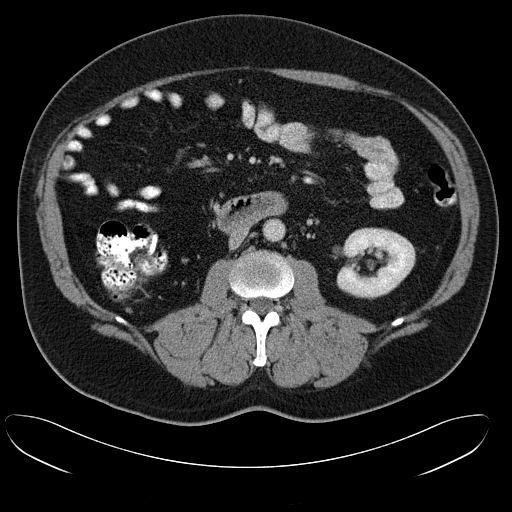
Picture 1: Axial slice of a contrast-enhanced CT (venous phase), soft-tissue window (W 400, L 50).
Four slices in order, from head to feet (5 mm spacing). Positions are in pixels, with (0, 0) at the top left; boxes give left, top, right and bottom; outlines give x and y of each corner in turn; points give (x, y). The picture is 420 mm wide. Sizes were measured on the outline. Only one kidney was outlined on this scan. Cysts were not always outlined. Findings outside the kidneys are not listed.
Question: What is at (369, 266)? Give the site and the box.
Answer: Left kidney (part 1 of 2), 8 mm in long axis; <box>368 260 373 269</box>.
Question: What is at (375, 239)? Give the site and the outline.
Answer: Left kidney (part 2 of 2), 70 × 58 mm, mean 150 HU; <outline>364 228 396 232 410 241 415 253 413 266 399 285 388 293 372 298 347 293 339 289 336 282 337 273 348 261 343 249 348 236 355 230</outline>.
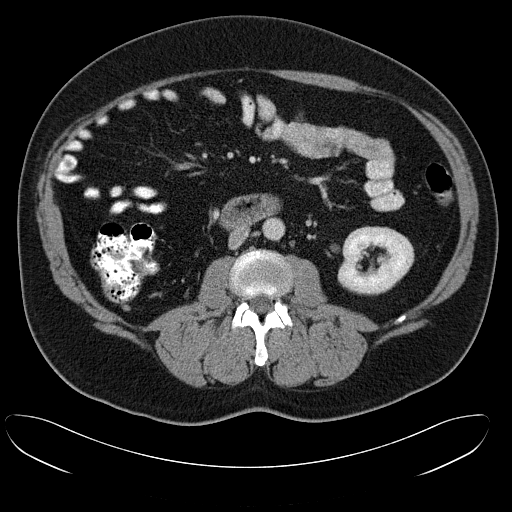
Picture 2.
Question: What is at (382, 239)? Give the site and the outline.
Answer: Left kidney, 68 × 57 mm, mean 155 HU; <outline>368 226 387 227 399 232 409 240 413 251 413 261 408 271 388 290 374 294 350 291 338 282 337 277 344 259 344 242 348 234 354 230</outline>.
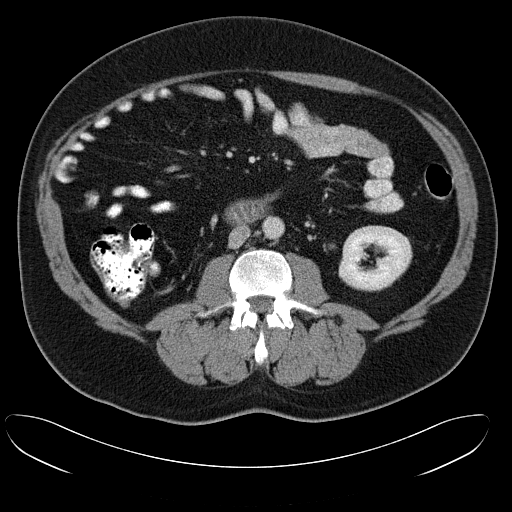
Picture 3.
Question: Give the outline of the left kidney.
Answer: <outline>370 225 397 230 409 240 411 250 410 263 406 270 390 286 377 291 353 288 338 274 347 237 354 230</outline>, 66 mm in long axis, mean 155 HU.
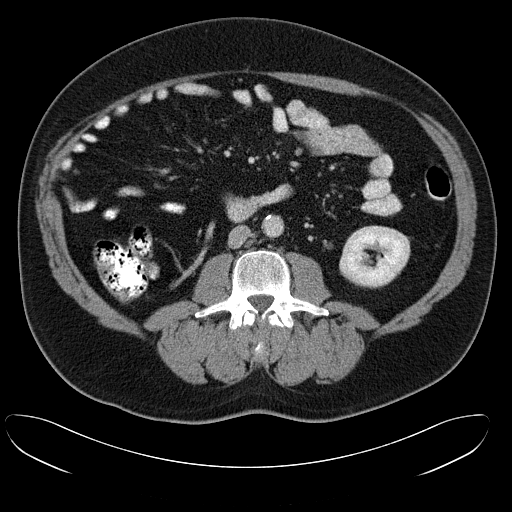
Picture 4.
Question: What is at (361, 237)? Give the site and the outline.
Answer: Left kidney, 63 × 50 mm; <outline>373 225 399 231 408 238 410 253 403 269 392 281 378 287 360 286 349 282 340 273 339 262 342 251 352 232</outline>.